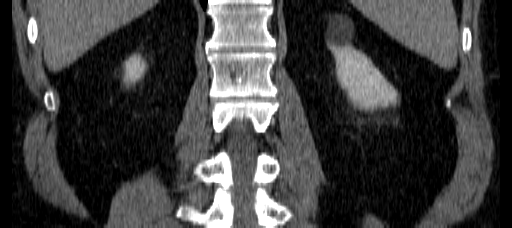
TECHNIQUE: Delayed-phase CT, coronal reformat, soft-tissue window (W 450, L 110).
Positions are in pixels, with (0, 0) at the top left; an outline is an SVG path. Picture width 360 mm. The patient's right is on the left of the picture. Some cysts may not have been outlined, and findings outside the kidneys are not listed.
FINDINGS:
1. The picture shows the right kidney, 27 mm in long axis; outline M138 53L142 54L147 61L148 65L143 80L138 82L132 88H126L123 84L120 76L122 72L123 61L130 54Z.
2. A left renal cyst is seen (26 × 21 mm); outline M333 14H344L350 18L352 22L353 30L352 38L349 45L341 49H338L333 45H327L326 43L325 33L328 27L330 15Z.
3. The left kidney is seen; outline M351 43L362 50L399 93L398 105L379 113H362L353 109L339 87L334 74V57L327 47L332 46L341 50Z.